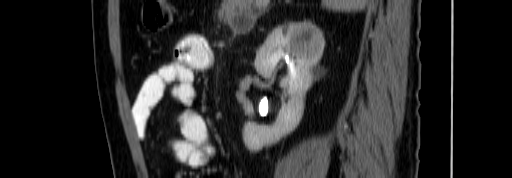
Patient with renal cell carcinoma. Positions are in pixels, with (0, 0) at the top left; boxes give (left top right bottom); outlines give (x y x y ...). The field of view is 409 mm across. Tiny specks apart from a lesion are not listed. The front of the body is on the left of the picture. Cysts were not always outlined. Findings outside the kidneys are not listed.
- Left kidney: outline (284 22 291 22 292 26 286 37 287 49 296 59 313 59 321 48 322 32 325 46 318 64 311 66 308 69 314 83 307 91 303 114 297 128 279 142 258 152 250 152 242 140 243 125 249 119 260 125 267 125 273 120 276 113 269 111 269 108 279 101 279 76 286 70 284 66 277 71 271 86 262 86 264 79 258 77 253 64 255 50 273 28)
- Left renal mass (part 1 of 2): 4 mm in long axis; box (283 29 286 33)
- Left renal mass (part 2 of 2): 33 × 30 mm, mean 85 HU; outline (294 22 312 22 321 32 320 48 313 58 296 58 287 48 287 37)
- Outer part of the left renal cyst: 14 × 12 mm; outline (311 66 322 66 326 70 323 77 317 80 312 76 309 70)
Sagittal reformat of a contrast-enhanced CT, soft-tissue window (W 450, L 110).